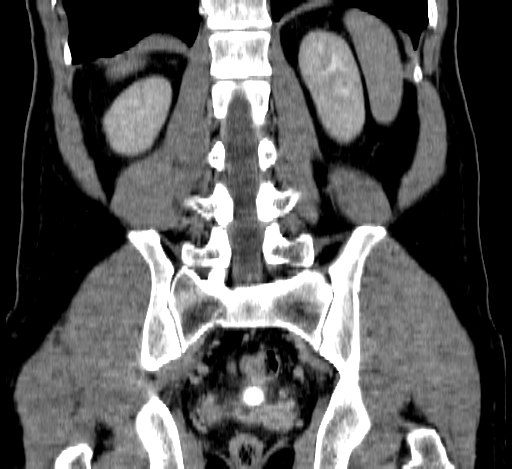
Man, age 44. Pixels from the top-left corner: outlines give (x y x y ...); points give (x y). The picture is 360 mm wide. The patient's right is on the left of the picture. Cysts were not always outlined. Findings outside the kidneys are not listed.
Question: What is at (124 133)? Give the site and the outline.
Answer: Right kidney, 6.3 cm in long axis; outline (159 75 167 79 171 85 170 106 160 130 149 147 135 155 125 155 114 151 103 129 103 117 113 99 133 82 141 78).
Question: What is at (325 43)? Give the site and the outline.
Answer: Left kidney, 8.3 cm in long axis; outline (317 28 335 32 345 39 351 50 361 79 364 122 361 130 350 141 337 141 325 130 301 74 299 51 302 39 307 32).
Delayed-phase CT, coronal reformat, soft-tissue window (W 300, L 70).